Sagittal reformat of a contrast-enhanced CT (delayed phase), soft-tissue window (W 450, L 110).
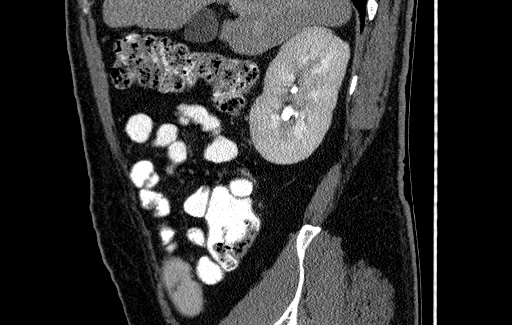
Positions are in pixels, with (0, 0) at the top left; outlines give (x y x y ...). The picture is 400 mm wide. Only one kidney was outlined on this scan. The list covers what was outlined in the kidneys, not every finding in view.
FINDINGS: The right kidney is seen (11.4 cm in long axis, averaging 180 HU); outline (312 26 326 28 347 42 349 51 329 125 319 146 308 157 290 164 269 161 253 144 249 121 252 105 263 91 266 71 280 46 304 28).